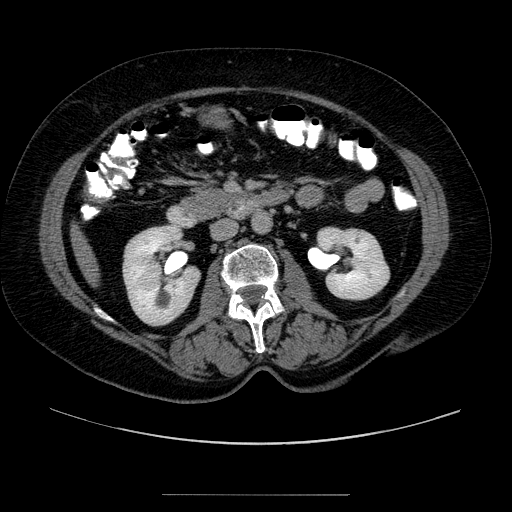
Picture 1: Axial slice of a delayed-phase CT, soft-tissue window (W 400, L 90).
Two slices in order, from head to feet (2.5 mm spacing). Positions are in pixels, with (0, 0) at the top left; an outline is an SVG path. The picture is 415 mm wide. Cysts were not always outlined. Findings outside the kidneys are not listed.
FINDINGS:
1. Right kidney: 85 mm in long axis; outline M168 224L174 225L182 231L188 254V263L198 267L200 277L190 302L183 313L165 325L152 326L143 323L131 308L122 277L124 249L133 235L143 230Z.
2. The picture shows a cyst in the middle part of the right kidney, 16 × 14 mm; outline M159 290H165L170 294V301L167 308H159L155 305V296Z.
3. The left kidney is seen (71 × 58 mm); outline M332 226L365 230L373 235L390 270L388 282L376 294L362 300L343 299L329 291L325 281L326 273L322 271V255L316 246L317 230Z.
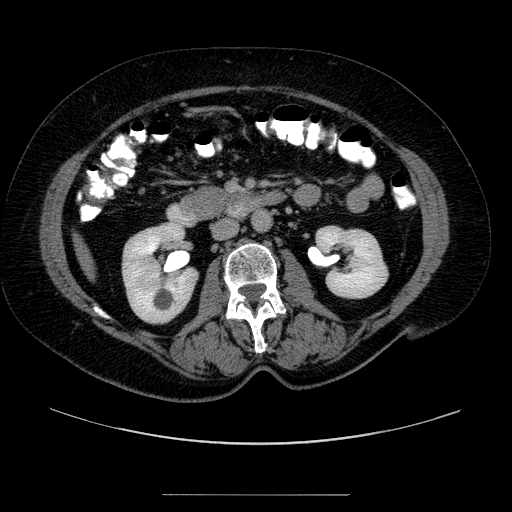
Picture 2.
FINDINGS:
1. The picture shows the right kidney, 85 × 64 mm; outline M173 222L184 229V240L190 254L188 265L195 267L199 275L191 298L183 311L166 323L152 324L143 321L131 309L121 274L122 252L131 235L146 228Z.
2. A cyst in the middle part of the right kidney is seen (18 mm in long axis); outline M163 288L171 292L173 299L170 307L164 310L156 309L153 302L155 292Z.
3. Left kidney: 71 mm in long axis; outline M334 225L344 229L365 230L374 235L388 268L389 276L384 286L373 294L359 299L343 298L329 291L325 281L327 270L322 267V256L316 248V230Z.